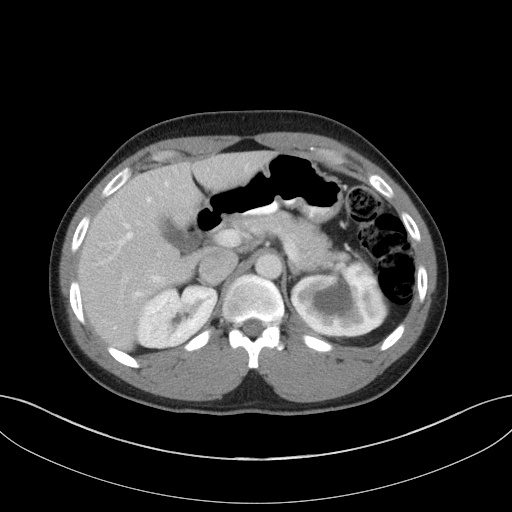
Contrast-enhanced CT (venous phase), axial slice, soft-tissue window (W 400, L 50).
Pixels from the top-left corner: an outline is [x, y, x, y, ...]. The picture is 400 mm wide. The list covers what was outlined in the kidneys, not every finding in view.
The picture shows the right kidney, 7.4 × 4.3 cm; outline [191, 284, 216, 290, 217, 299, 207, 322, 180, 345, 158, 348, 144, 347, 137, 342, 135, 331, 144, 303, 157, 293, 171, 288, 180, 292]. The picture shows the left kidney, 7.8 × 6.2 cm; outline [356, 259, 368, 263, 388, 304, 388, 314, 383, 323, 365, 334, 350, 337, 327, 336, 305, 323, 291, 300, 291, 290, 301, 277, 336, 272].